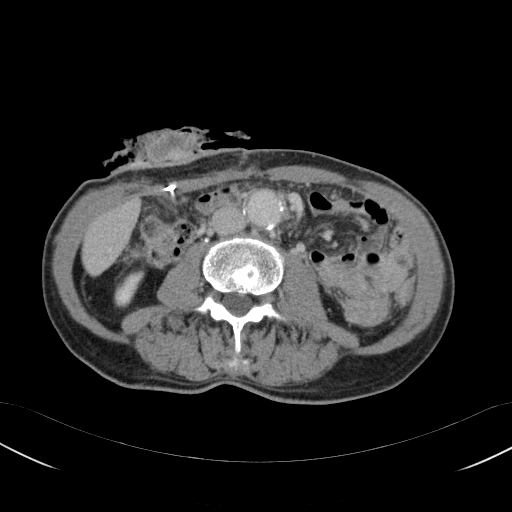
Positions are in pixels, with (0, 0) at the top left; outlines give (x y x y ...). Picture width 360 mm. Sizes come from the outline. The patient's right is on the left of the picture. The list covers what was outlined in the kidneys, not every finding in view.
Right kidney: 30 × 15 mm; outline (137 271 143 272 143 277 128 305 123 307 116 306 114 301 114 292 116 285 129 273).
Contrast-enhanced CT, axial slice, soft-tissue window (W 400, L 50).